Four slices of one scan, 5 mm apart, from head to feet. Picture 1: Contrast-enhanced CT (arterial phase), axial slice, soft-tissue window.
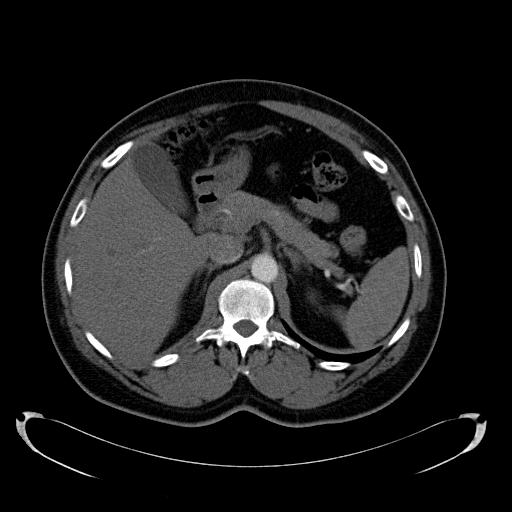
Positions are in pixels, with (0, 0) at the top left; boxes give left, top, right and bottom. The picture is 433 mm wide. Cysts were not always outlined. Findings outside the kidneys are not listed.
Left kidney: 11 × 8 mm; <box>308 292 316 302</box>.
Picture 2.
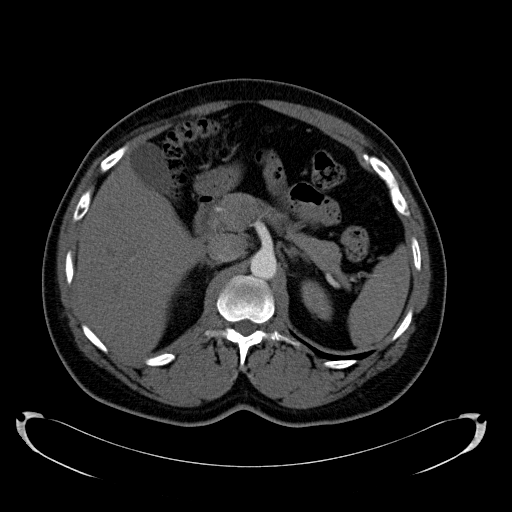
Left kidney: 40 × 21 mm; <box>301 279 332 319</box>.
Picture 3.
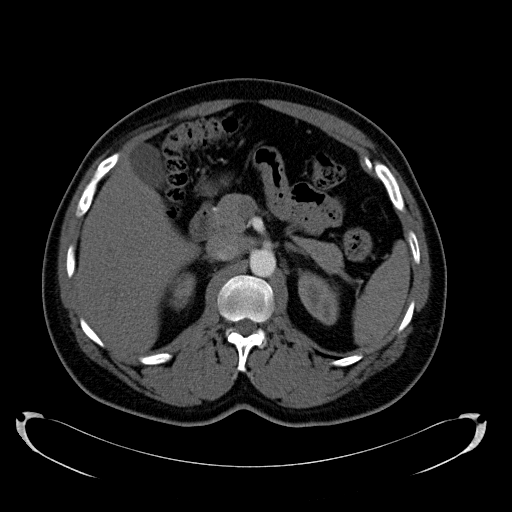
Right kidney: 34 mm in long axis; <box>169 272 195 309</box>. The picture shows the left kidney, 53 mm in long axis; <box>298 271 339 325</box>.
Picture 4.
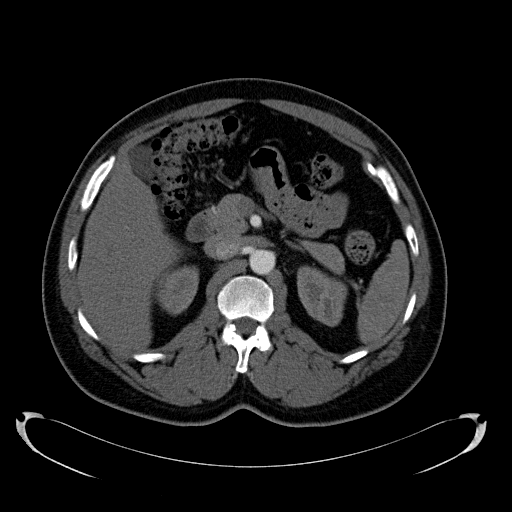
Right kidney: 47 × 33 mm; <box>155 265 199 315</box>. The left kidney is seen (59 mm in long axis); <box>297 265 347 326</box>.